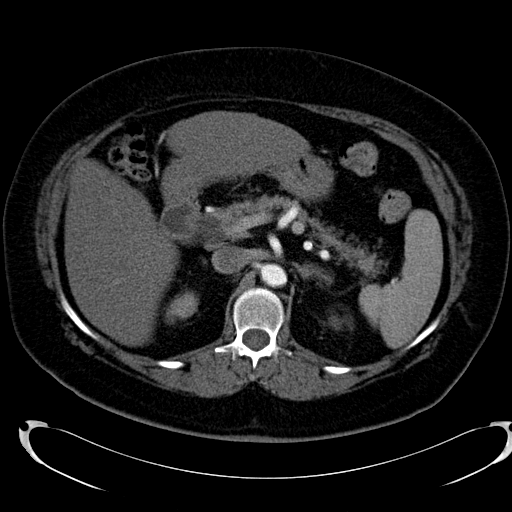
Picture 1: Axial slice of a contrast-enhanced CT (arterial phase), soft-tissue window (W 400, L 90).
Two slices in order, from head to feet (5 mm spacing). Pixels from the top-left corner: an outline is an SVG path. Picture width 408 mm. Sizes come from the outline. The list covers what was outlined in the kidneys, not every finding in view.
FINDINGS:
1. The right kidney is seen (33 mm in long axis); outline M185 290L193 291L198 296L199 299L197 310L184 319H177L171 324H168L165 320V313L170 299L174 296Z.
2. Left kidney: 21 mm in long axis; outline M331 314H336L340 318H343L345 316H349L352 320V327L351 328L343 323L342 328L336 329L328 324V318Z.
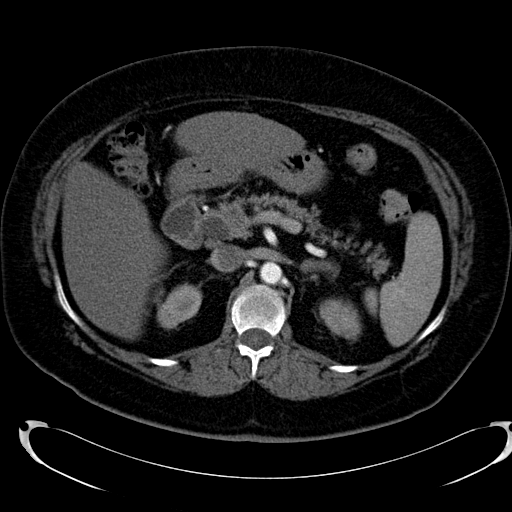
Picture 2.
FINDINGS:
1. Right kidney: 43 mm in long axis; outline M187 283L198 286L201 295L198 312L176 327H161L156 318L157 301L160 299L164 300L178 285Z.
2. The picture shows the left kidney, 41 × 27 mm; outline M330 298H340L352 303L357 310L361 326L356 340L347 339L330 331L319 313L321 302Z.